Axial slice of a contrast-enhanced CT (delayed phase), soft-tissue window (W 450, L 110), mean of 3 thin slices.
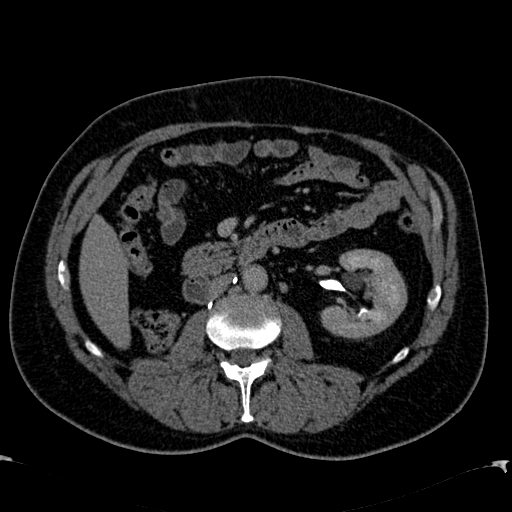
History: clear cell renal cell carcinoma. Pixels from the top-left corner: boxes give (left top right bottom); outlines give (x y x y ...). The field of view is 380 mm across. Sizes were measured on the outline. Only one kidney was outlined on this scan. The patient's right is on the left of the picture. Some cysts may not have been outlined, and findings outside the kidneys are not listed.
FINDINGS:
1. The left kidney (part 1 of 2) is seen (4 × 3 mm); box (334 268 339 271).
2. The picture shows the left kidney (part 2 of 2), 72 × 61 mm, about 120 HU; outline (356 249 381 252 392 260 405 284 407 298 399 315 383 330 363 339 349 339 325 329 319 312 335 304 336 297 343 298 357 310 362 306 372 307 371 299 364 297 364 284 355 289 347 288 355 296 354 298 346 292 325 288 326 281 331 278 346 285 343 276 347 271 339 262 341 255).